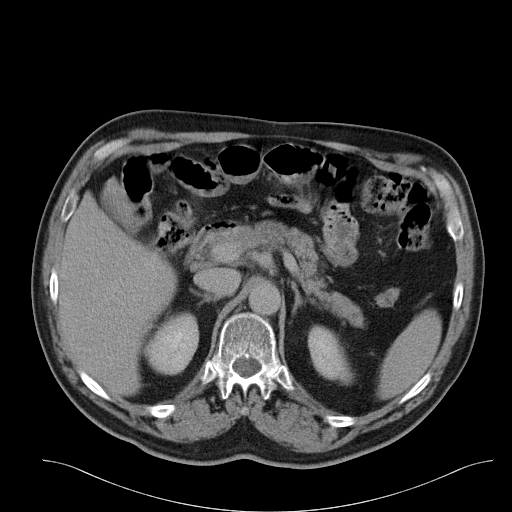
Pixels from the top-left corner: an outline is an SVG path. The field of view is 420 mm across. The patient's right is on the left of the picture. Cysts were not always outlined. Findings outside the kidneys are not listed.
FINDINGS:
1. The picture shows the right kidney, 5.7 × 3.9 cm, mean 100 HU; outline M188 312L195 315L197 321L198 340L193 356L184 370L176 374L169 375L156 372L144 357V346L147 340L169 315Z.
2. Left kidney: 5.7 × 2.9 cm, mean 90 HU; outline M311 326H325L338 336L354 373L351 383L343 384L325 378L315 370L307 344Z.
Axial slice of a delayed-phase CT, soft-tissue window (W 400, L 50).